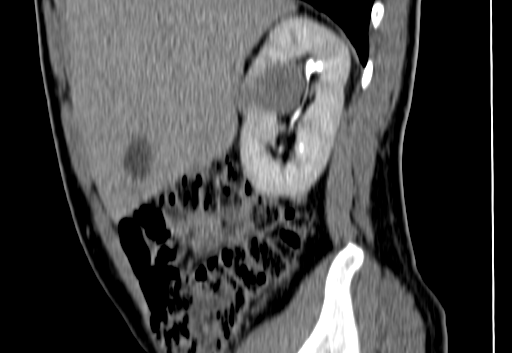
TECHNIQUE: Sagittal reformat of a delayed-phase CT, soft-tissue window (W 300, L 70).
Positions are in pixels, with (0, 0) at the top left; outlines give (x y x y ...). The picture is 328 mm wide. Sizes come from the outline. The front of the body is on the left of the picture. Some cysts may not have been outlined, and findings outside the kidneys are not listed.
FINDINGS: The right kidney is seen (12.0 cm in long axis); outline (296 14 306 15 328 26 349 44 351 64 344 90 342 119 326 168 307 194 297 191 288 198 263 196 242 173 239 152 241 113 255 108 286 114 281 119 288 125 288 114 300 104 308 85 300 68 286 63 268 65 253 81 243 80 274 24).